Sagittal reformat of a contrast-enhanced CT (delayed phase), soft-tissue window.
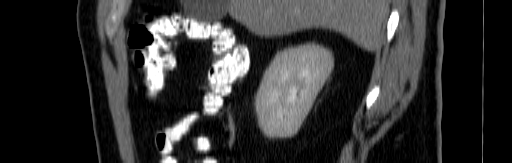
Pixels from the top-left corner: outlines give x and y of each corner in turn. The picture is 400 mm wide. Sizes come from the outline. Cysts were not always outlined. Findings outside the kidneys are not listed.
The picture shows the right kidney, 86 × 47 mm; <outline>304 42 317 42 329 48 333 54 333 69 294 136 278 136 273 139 264 136 257 124 253 103 264 71 276 52 283 48</outline>.